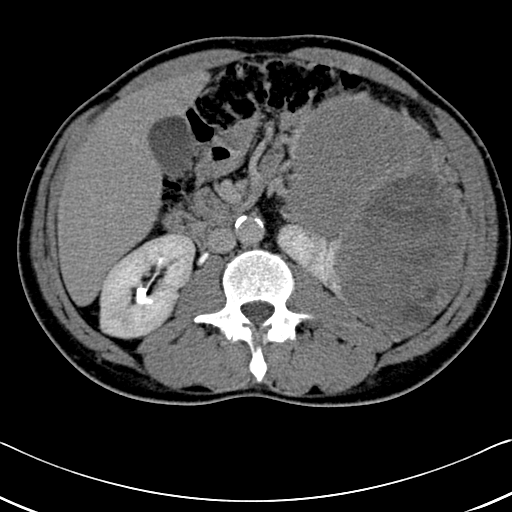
Picture 1: Contrast-enhanced CT (delayed phase), axial slice, soft-tissue window.
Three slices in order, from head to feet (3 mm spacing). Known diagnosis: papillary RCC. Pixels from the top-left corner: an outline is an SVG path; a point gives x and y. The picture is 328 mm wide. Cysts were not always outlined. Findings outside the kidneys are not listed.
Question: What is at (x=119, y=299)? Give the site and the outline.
Answer: Right kidney, 82 × 50 mm; outline M179 234L190 238L194 247L192 271L189 281L179 291L171 316L156 330L143 336L123 338L103 333L99 328V296L103 281L113 264L132 249L157 236Z.
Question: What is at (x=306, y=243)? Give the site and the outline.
Answer: Left kidney; outline M293 224L304 232L327 242L330 257L326 283L283 252L277 239L283 226Z.
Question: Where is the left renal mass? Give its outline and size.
Answer: Outline M364 92L393 110L404 112L416 120L436 140L443 151L446 176L457 186L470 216L472 231L466 243L464 265L457 293L424 329L400 340H394L384 332L351 314L327 285L331 257L327 241L303 232L291 223L283 213L287 180L291 171L289 148L293 141V133L310 109L325 99L336 95Z, 163 × 108 mm.
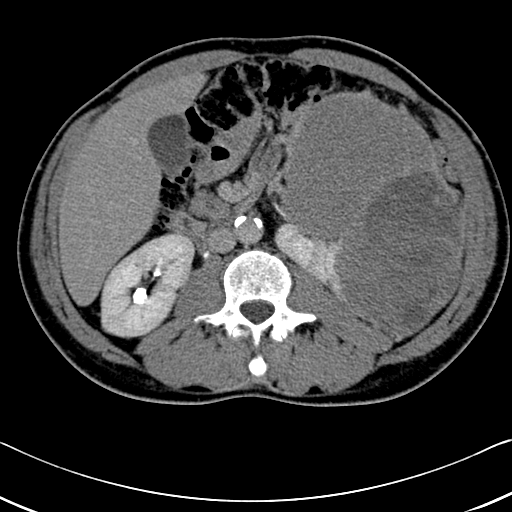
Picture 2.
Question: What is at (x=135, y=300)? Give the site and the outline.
Answer: Right kidney, 81 × 47 mm; outline M179 234L191 239L194 253L190 275L185 286L179 290L169 315L157 328L144 335L123 337L106 333L102 328L99 313L104 282L112 267L145 241L160 235Z.
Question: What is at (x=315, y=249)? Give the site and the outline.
Answer: Left kidney; outline M287 222L300 233L327 245L331 253V262L327 281L318 279L277 246L276 233L282 224Z.
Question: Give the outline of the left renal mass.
Answer: Outline M368 91L380 100L396 108H403L416 118L441 152L446 179L459 192L460 203L466 211L470 227L464 243L455 292L451 300L433 315L425 326L404 337L386 333L352 314L347 305L339 299L325 282L331 274L332 253L327 245L300 233L281 214V194L286 183L284 175L287 169L286 146L290 130L305 106L319 101L321 97L335 92Z, 163 × 108 mm.
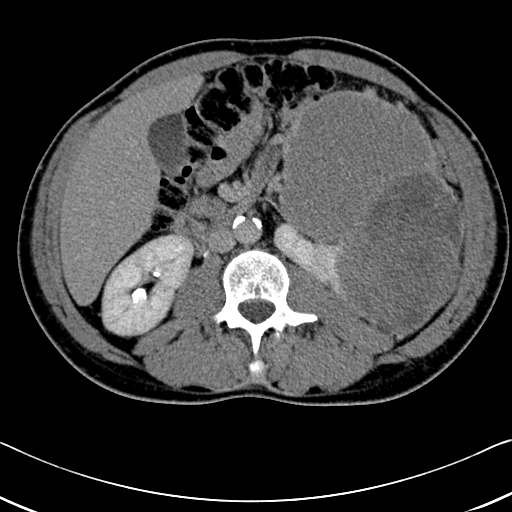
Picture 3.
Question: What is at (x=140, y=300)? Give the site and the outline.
Answer: Right kidney, 79 × 46 mm; outline M176 234L190 239L193 254L189 273L163 320L145 333L134 336H120L105 329L101 315L103 290L117 263L147 241L160 235Z.
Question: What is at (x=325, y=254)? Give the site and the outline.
Answer: Left kidney; outline M286 222L296 233L333 250L330 279L325 281L318 279L282 253L275 244L277 227Z.
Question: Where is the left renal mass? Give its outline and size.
Answer: Outline M370 90L384 101L402 105L417 115L440 153L443 166L441 175L457 194L463 208L466 230L454 292L423 327L404 336L391 334L350 310L325 282L332 276L333 250L296 233L280 212L283 144L289 126L304 103L317 100L328 92Z, 164 mm in long axis.